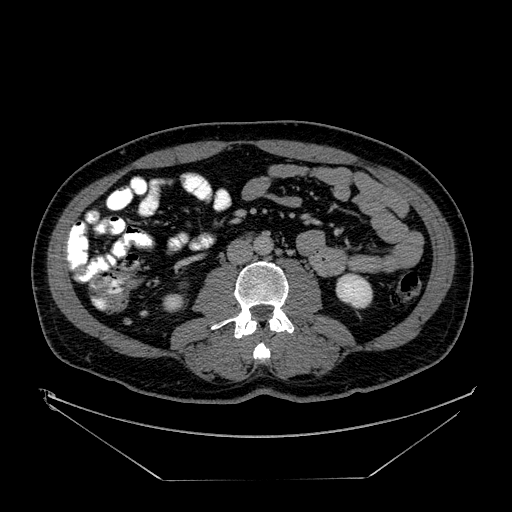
Picture 1: Contrast-enhanced CT, axial slice, soft-tissue window (W 400, L 90).
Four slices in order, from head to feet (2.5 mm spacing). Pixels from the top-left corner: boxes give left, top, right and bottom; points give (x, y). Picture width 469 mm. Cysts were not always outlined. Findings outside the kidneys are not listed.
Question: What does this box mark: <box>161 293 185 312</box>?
Answer: Right kidney (part 1 of 2), 23 × 19 mm.
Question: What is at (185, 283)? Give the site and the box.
Answer: Right kidney (part 2 of 2), 9 × 6 mm; <box>179 282 187 288</box>.
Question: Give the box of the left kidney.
Answer: <box>335 273 372 309</box>, 40 × 31 mm.
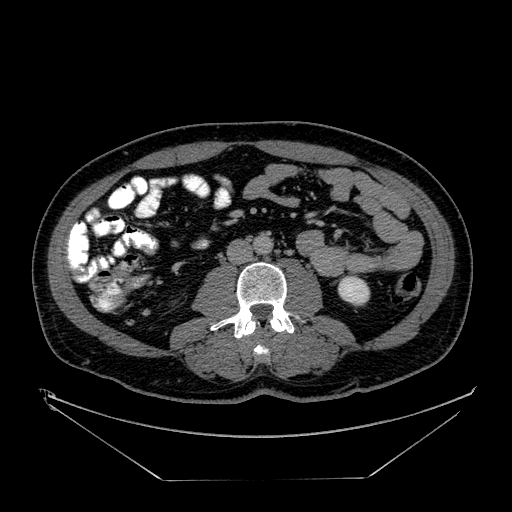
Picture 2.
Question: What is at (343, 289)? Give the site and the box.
Answer: Left kidney, 33 × 26 mm, mean 165 HU; <box>337 275 370 306</box>.
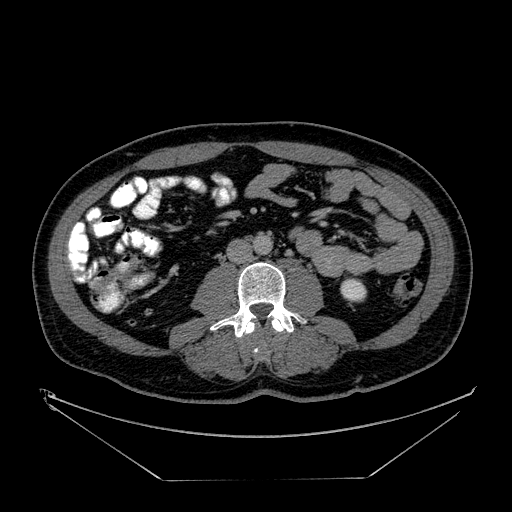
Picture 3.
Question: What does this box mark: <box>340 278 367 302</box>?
Answer: Left kidney, 27 × 23 mm, mean 150 HU.
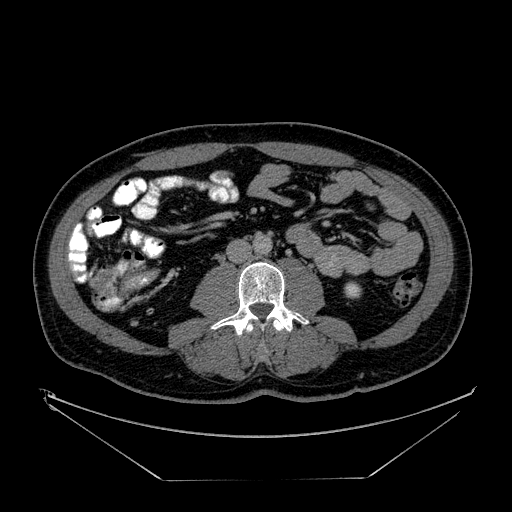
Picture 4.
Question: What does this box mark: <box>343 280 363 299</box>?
Answer: Left kidney, 19 × 18 mm.